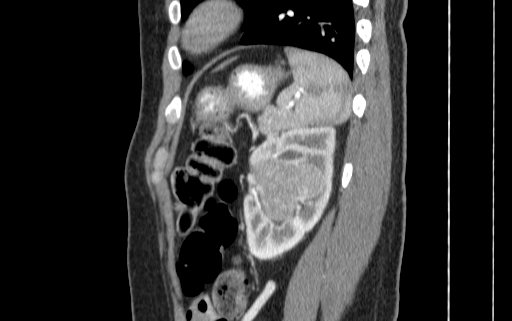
Contrast-enhanced CT (arterial phase), sagittal reformat, soft-tissue window.
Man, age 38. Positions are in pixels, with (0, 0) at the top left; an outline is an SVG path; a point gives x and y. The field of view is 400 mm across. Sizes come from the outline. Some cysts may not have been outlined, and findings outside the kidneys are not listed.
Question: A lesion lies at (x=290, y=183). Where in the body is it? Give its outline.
Answer: Left renal mass, 58 × 48 mm; outline M272 157L313 166L323 178L322 191L317 195L299 200L293 214L286 220H276L265 214L252 177L253 165Z.
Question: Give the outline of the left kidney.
Answer: Outline M333 127L335 148L331 190L319 220L301 241L273 260L257 259L252 256L247 243L243 200L249 189L247 177L252 151L267 136H278L287 130Z.
Pathology of the left renal mass: chromophobe renal cell carcinoma.